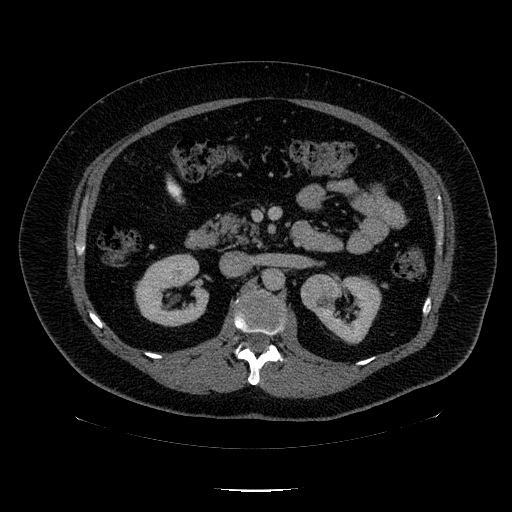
Contrast-enhanced CT, axial slice, soft-tissue window (W 450, L 110).
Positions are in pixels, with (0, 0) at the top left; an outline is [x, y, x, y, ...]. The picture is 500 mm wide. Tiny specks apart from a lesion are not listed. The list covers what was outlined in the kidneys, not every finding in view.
The right kidney is seen (77 × 71 mm, about 135 HU); outline [174, 254, 190, 254, 199, 267, 193, 279, 201, 280, 202, 286, 208, 294, 204, 313, 192, 322, 179, 326, 164, 326, 141, 315, 135, 300, 135, 288, 148, 267]. A left renal mass is seen (40 × 36 mm, averaging 110 HU); outline [314, 274, 325, 274, 329, 276, 339, 287, 338, 296, 332, 306, 328, 309, 310, 309, 303, 305, 301, 299, 300, 288, 308, 277]. The left kidney is seen (about 130 HU); outline [350, 276, 365, 277, 371, 280, 381, 293, 380, 306, 364, 339, 355, 344, 340, 339, 311, 310, 328, 310, 334, 303, 340, 317, 345, 316, 345, 309, 352, 304, 354, 298, 349, 293, 348, 301, 343, 295, 337, 298, 340, 287, 331, 277, 342, 280].
The left renal mass proved to be renal cell carcinoma of the clear cell type.